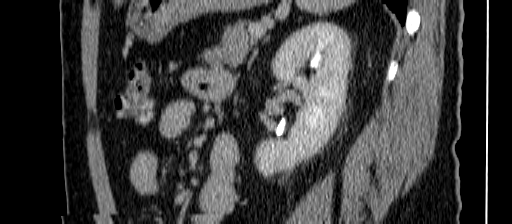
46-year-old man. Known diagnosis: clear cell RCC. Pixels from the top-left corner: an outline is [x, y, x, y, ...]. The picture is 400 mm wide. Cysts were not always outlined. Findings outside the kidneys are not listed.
FINDINGS: The picture shows the left kidney, 133 mm in long axis; outline [311, 22, 331, 22, 341, 26, 352, 46, 346, 108, 321, 152, 289, 172, 276, 172, 266, 178, 256, 168, 254, 155, 260, 141, 275, 136, 280, 129, 282, 116, 276, 111, 274, 100, 277, 81, 273, 75, 273, 58, 285, 38, 301, 26].
Sagittal reformat of a delayed-phase CT, soft-tissue window (W 360, L 60).